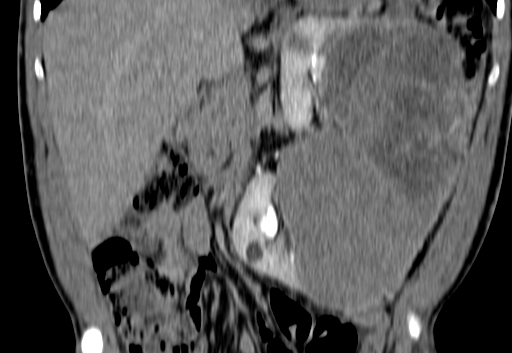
Coronal reformat of a contrast-enhanced CT (delayed phase), soft-tissue window (W 300, L 70).
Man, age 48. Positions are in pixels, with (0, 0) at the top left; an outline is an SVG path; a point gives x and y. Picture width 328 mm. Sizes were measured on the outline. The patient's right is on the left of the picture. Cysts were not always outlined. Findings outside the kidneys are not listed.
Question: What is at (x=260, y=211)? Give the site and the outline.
Answer: Left kidney (part 1 of 2); outline M262 174H272L275 179L272 195L285 232L292 280L288 286L254 271L236 252L232 241L234 218L248 184Z.
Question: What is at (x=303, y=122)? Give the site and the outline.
Answer: Left kidney (part 2 of 2); outline M323 15L347 17L343 24L328 36L324 44L326 57L322 72L324 102L333 124L321 128L320 118L315 112L311 119L315 130L295 131L284 122L281 112V52L305 57L313 52L316 46L314 36L298 25V21L303 17Z.
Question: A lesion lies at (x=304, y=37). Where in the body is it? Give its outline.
Answer: Left renal mass (part 1 of 2), 27 mm in long axis; outline M297 21V25L301 29L314 37L315 46L313 52L309 55L303 56L293 52L281 51V45L277 38V33L280 26L290 25Z.
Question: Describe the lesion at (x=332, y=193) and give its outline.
Answer: Left renal mass (part 2 of 2), 203 × 113 mm; outline M399 3L412 7L418 19L434 25L441 33L451 36L457 42L464 55L461 68L465 77L478 96L477 108L471 123L470 139L461 156L450 197L428 232L422 247L402 280L385 296L382 303L340 313L320 308L289 286L293 280V271L287 237L273 195L277 166L283 147L299 138L302 132L334 126L323 88V72L327 57L325 44L328 37L346 19L358 16H377L383 13L387 7Z.
The left renal mass proved to be papillary renal cell carcinoma.